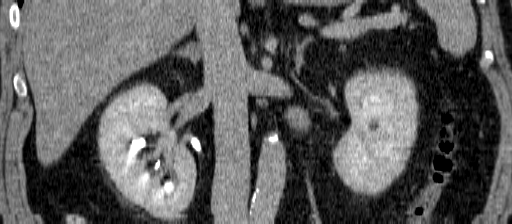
Coronal reformat of a delayed-phase CT, soft-tissue window.
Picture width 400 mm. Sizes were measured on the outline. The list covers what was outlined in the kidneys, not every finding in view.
The picture shows the right kidney, 10.8 × 7.0 cm. Left renal cyst: 1.0 × 0.9 cm. The picture shows the left kidney, 10.3 × 6.0 cm.